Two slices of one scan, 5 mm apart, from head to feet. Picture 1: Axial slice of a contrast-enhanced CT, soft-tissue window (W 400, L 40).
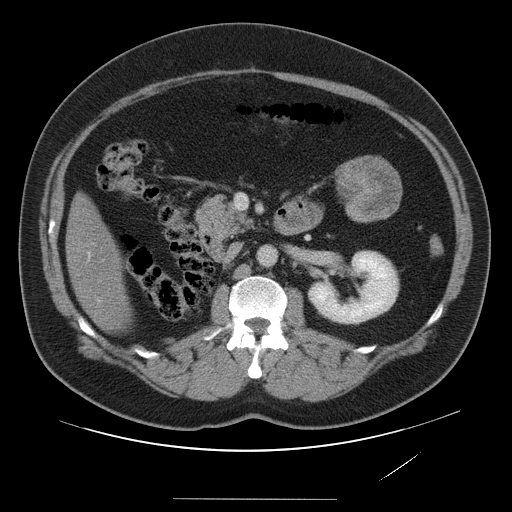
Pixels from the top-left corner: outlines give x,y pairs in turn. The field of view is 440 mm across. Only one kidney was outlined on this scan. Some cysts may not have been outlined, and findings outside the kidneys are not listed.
- Left kidney: 81 mm in long axis; outline (357,251,377,251,391,260,398,272,400,288,393,305,376,317,357,324,335,322,321,316,308,298,311,284,323,272,339,264,349,263)
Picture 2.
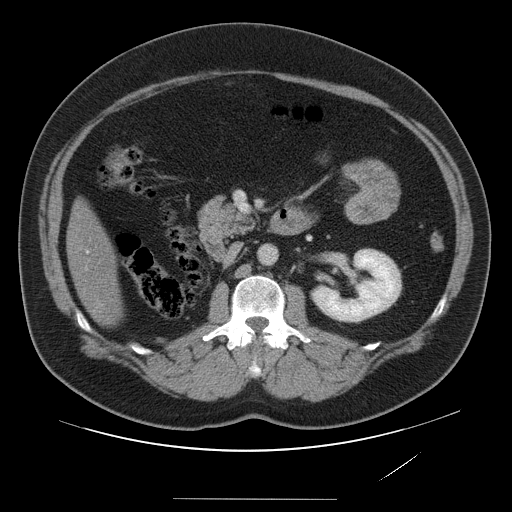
- Left kidney: 81 × 58 mm; outline (370,248,381,251,394,260,401,271,401,293,393,305,372,317,358,322,340,321,326,315,311,298,312,289,320,284,326,275,337,282,341,297,354,297,354,288,348,284,346,275,341,270,335,273,333,271,347,259,352,260,354,252,360,249)